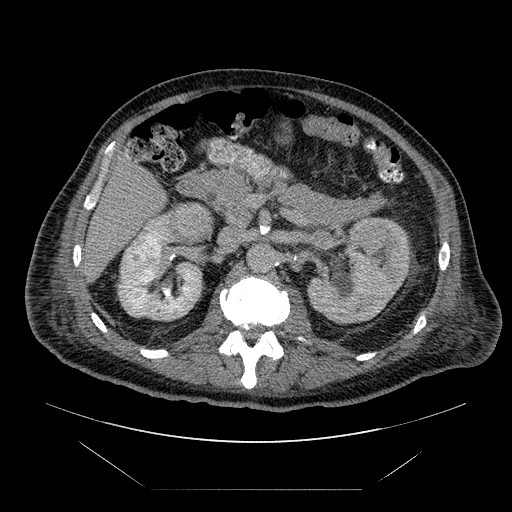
Picture 1: Contrast-enhanced CT, axial slice, soft-tissue window (W 360, L 60).
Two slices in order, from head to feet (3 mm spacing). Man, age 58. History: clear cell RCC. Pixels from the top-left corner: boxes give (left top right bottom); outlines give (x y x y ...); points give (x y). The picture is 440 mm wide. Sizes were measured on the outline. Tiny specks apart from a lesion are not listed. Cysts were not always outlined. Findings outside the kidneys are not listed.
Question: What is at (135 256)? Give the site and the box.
Answer: Outer part of the cyst in the right kidney, 6 × 5 mm; box (133 255 139 260).
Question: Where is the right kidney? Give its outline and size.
Answer: Outline (156 217 155 221 161 221 161 235 167 240 192 245 202 271 201 297 185 315 170 321 135 318 129 315 120 305 116 290 123 252 148 221), 91 × 75 mm.
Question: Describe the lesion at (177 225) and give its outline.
Answer: Mass in the right kidney, 51 × 37 mm, mean 90 HU; outline (188 202 201 203 211 211 214 219 209 239 192 244 167 240 162 235 164 228 161 221 155 220 174 204).
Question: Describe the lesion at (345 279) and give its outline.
Answer: Outer part of the left renal cyst, 25 × 17 mm; outline (345 271 349 274 353 283 353 291 350 295 345 297 340 296 336 288 331 284 331 279 334 272).
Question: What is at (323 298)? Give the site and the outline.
Answer: Left kidney, 104 × 66 mm, mean 90 HU; outline (367 217 380 217 398 223 408 236 408 273 383 309 373 318 345 324 336 323 315 311 307 294 307 286 312 278 325 273 342 298 354 291 354 282 347 272 346 258 342 260 342 270 335 271 333 263 342 255 349 230 354 223).
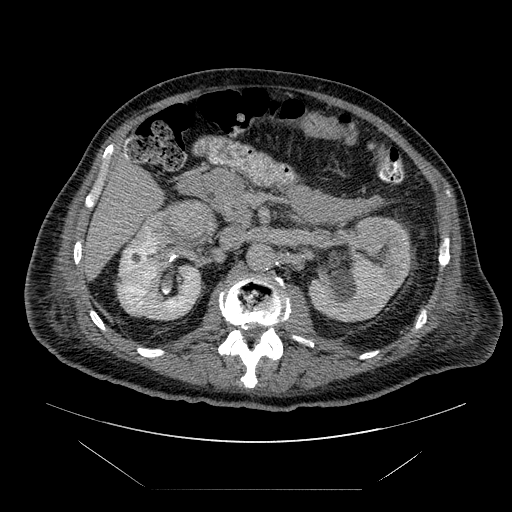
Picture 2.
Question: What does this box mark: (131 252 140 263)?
Answer: Cyst in the right kidney, 11 mm in long axis.
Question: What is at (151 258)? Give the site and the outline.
Answer: Right kidney, 88 × 78 mm; outline (143 223 156 241 195 248 199 258 201 293 191 310 180 318 160 320 135 317 124 311 117 298 115 284 121 251).
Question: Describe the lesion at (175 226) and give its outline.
Answer: Mass in the right kidney, 62 mm in long axis, mean 80 HU; outline (186 199 207 204 215 215 217 225 211 242 193 248 157 241 145 222 148 216 169 203).
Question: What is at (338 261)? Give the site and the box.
Answer: Left kidney (part 1 of 2), 8 mm in long axis; box (335 256 342 264).
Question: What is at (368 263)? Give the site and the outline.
Answer: Left kidney (part 2 of 2), mean 90 HU; outline (370 216 386 217 400 223 408 232 410 243 408 274 380 311 371 318 346 322 329 318 312 306 308 293 309 285 313 279 325 274 328 286 336 301 346 303 353 297 357 285 348 270 350 261 346 257 345 242 356 223).
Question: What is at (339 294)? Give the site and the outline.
Answer: Outer part of the left renal cyst, 30 × 23 mm; outline (341 268 346 269 352 273 356 285 353 298 345 302 336 301 328 286 328 279 332 272).